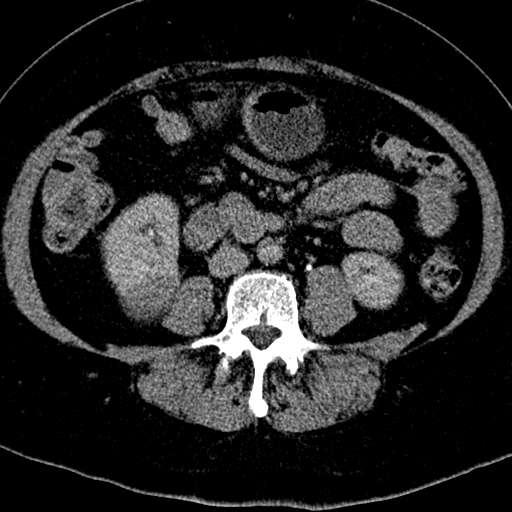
Picture 1: Axial slice of a delayed-phase CT, soft-tissue window.
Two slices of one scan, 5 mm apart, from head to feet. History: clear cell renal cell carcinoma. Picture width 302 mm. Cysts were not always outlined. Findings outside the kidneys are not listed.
The right kidney is seen (65 × 52 mm). The outer part of the right renal mass is seen (36 × 24 mm). The left kidney is seen (40 mm in long axis).
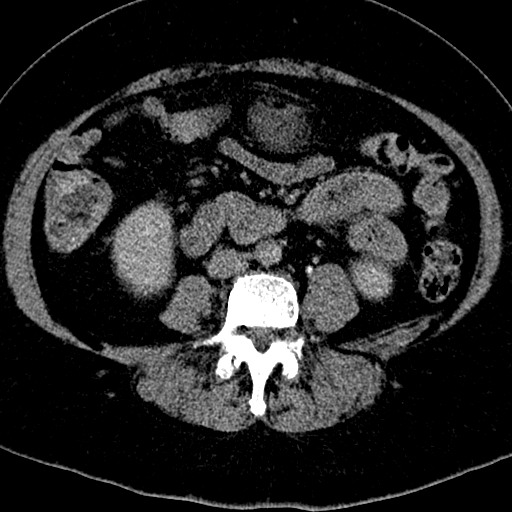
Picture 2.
The outer part of the right renal mass is seen (6 mm in long axis). The picture shows the right kidney, 58 mm in long axis. The left kidney is seen (30 × 23 mm).